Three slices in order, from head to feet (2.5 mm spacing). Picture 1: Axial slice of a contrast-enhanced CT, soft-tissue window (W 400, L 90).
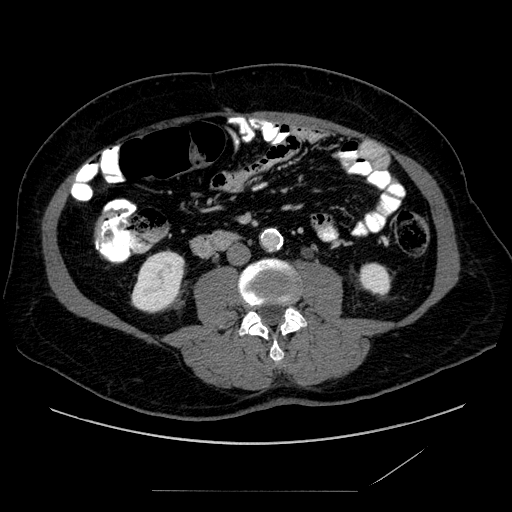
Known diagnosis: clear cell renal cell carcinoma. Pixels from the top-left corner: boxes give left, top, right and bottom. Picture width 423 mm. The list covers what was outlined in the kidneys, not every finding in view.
The right kidney is seen (58 × 40 mm, mean 190 HU); <box>131 251 184 312</box>. The picture shows a cyst in the lower pole of the right kidney, 6 × 3 mm; <box>183 264 186 271</box>. The picture shows the left kidney, 31 × 26 mm, averaging 180 HU; <box>360 262 391 295</box>.
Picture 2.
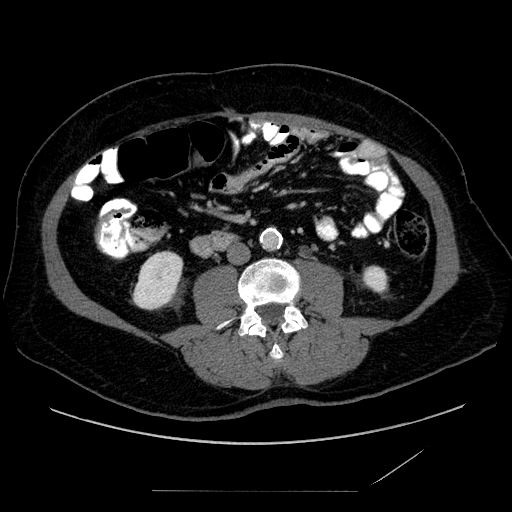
The picture shows the right kidney, 56 × 38 mm, about 185 HU; <box>132 251 182 310</box>. Left kidney: 26 × 20 mm, about 165 HU; <box>362 265 388 293</box>.
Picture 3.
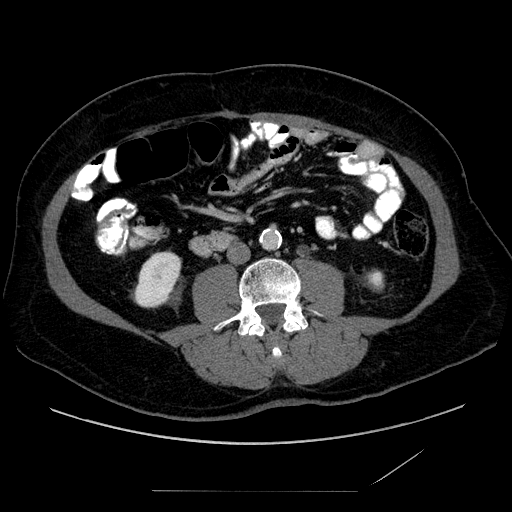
The picture shows the right kidney, 53 mm in long axis, mean 185 HU; <box>133 252 181 308</box>. Left kidney: 20 mm in long axis; <box>366 268 384 290</box>.